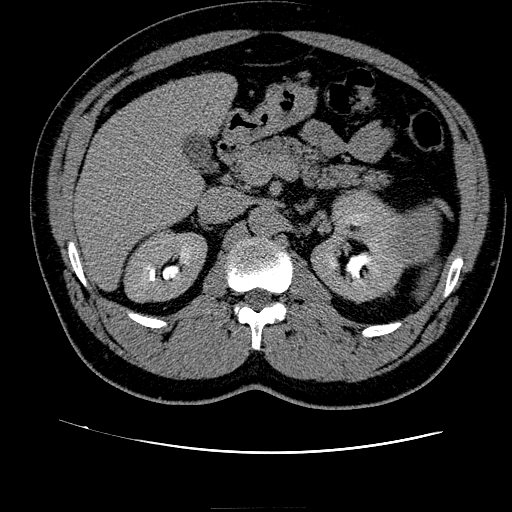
Picture 1: Contrast-enhanced CT (delayed phase), axial slice, soft-tissue window, mean of 5 thin slices.
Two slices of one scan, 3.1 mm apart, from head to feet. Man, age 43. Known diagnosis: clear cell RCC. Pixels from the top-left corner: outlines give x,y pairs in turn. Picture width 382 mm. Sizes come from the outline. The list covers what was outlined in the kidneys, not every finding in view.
The right kidney is seen (7.2 × 4.9 cm); outline (168,230,176,233,193,232,204,237,207,246,204,261,197,277,182,294,166,301,142,303,128,297,124,281,126,268,141,243,154,234). The left kidney is seen (8.6 cm in long axis); outline (359,189,372,194,386,206,384,245,388,252,405,266,392,289,380,297,358,304,332,292,313,268,310,258,313,248,333,232,328,231,335,200,347,191). The picture shows the outer part of the mass in the left kidney, 5.0 cm in long axis; outline (420,205,431,205,438,210,440,217,438,246,427,260,406,266,388,252,385,245,387,206,404,214).
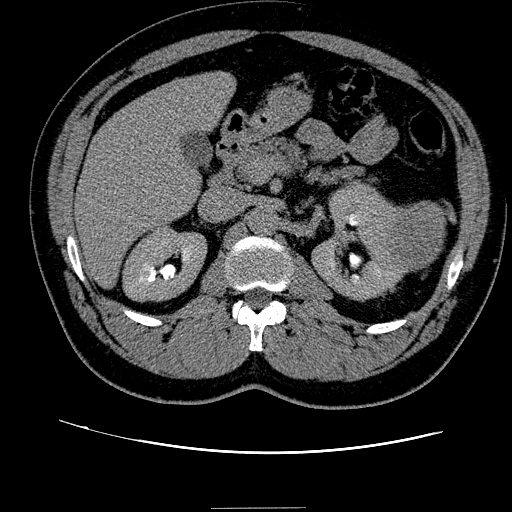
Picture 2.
Right kidney: 7.3 × 5.1 cm; outline (164,226,177,232,197,232,205,237,207,249,202,266,184,292,157,302,139,302,126,295,123,286,125,264,143,238). Left kidney: outline (356,183,369,186,382,197,375,247,382,258,405,272,392,289,362,302,336,293,317,272,311,259,313,248,334,232,333,221,327,219,332,193). The picture shows the outer part of the mass in the left kidney, 6.1 × 5.8 cm; outline (382,198,393,206,401,207,427,200,435,202,443,210,445,223,442,248,426,266,406,271,379,255,375,244,381,223).